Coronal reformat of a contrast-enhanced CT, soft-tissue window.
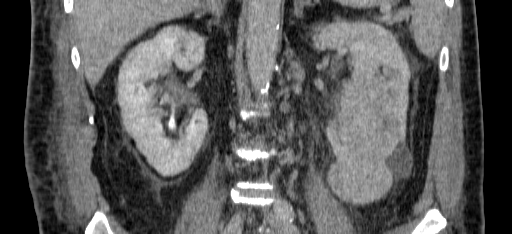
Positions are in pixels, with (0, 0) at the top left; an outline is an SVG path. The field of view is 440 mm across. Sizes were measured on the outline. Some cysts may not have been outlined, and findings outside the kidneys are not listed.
[{"finding": "right kidney", "details": "13.1 × 7.7 cm", "outline": "M176 24L205 38L200 79L192 89L207 114L209 126L202 146L188 168L174 175H163L148 163L122 125L116 98V81L120 65L132 47L152 37L164 26Z"}, {"finding": "left kidney (part 1 of 2)", "outline": "M332 100L336 109L337 136L341 148L336 158L325 131L328 107Z"}, {"finding": "left kidney (part 2 of 2)", "outline": "M337 19H365L385 26L393 33L408 60L410 77L407 111L394 89L383 79L345 81L351 72L346 64L335 69L334 51L314 48L311 35L313 26Z"}, {"finding": "cyst or adjoining cysts in the left kidney", "details": "11.1 cm in long axis", "outline": "M377 79L387 82L394 89L406 112L405 141L413 159L411 172L408 177L394 182L386 196L375 202L358 205L344 202L333 193L326 180L331 164L342 149L338 137L337 108L333 99L336 81Z"}]